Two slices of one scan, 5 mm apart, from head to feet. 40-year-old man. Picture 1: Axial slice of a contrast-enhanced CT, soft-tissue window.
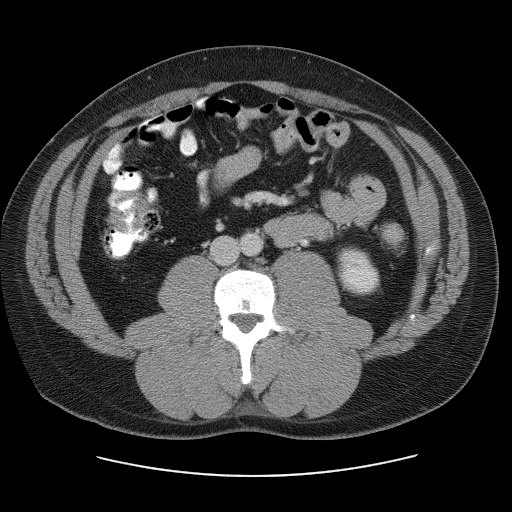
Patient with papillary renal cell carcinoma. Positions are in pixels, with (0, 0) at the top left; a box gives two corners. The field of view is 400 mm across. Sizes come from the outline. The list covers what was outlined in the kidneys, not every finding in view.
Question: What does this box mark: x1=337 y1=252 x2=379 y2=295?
Answer: Left kidney, 38 mm in long axis.
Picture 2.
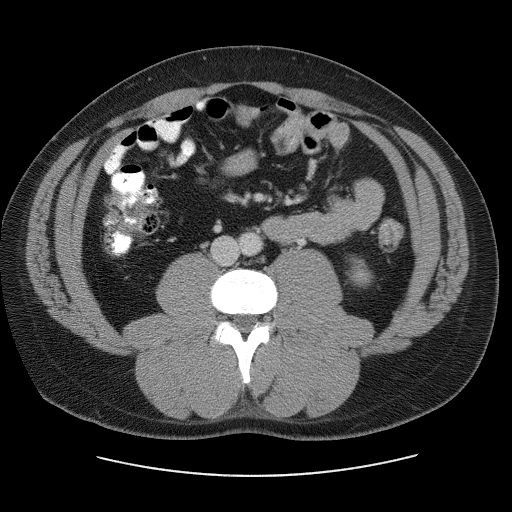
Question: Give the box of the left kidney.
Answer: Box x1=348 y1=264 x2=372 y2=286, 20 mm in long axis.